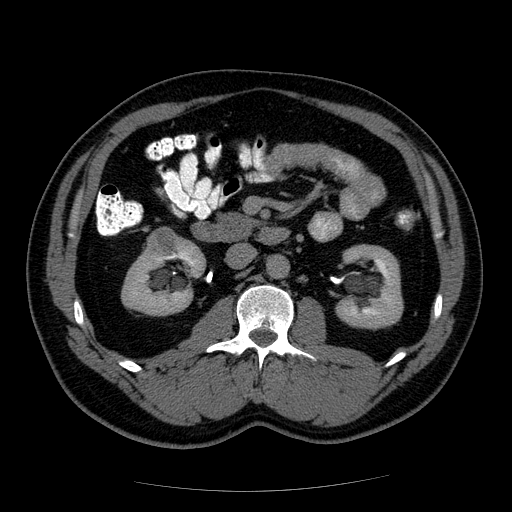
Delayed-phase CT, axial slice, soft-tissue window.
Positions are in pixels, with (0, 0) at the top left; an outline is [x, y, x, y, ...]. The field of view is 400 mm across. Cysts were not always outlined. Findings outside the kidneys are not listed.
The picture shows a mass in the right kidney, 2.7 × 2.5 cm; outline [157, 228, 171, 228, 177, 235, 177, 252, 164, 258, 155, 258, 150, 255, 146, 249, 147, 237]. Right kidney: 7.5 cm in long axis; outline [179, 236, 194, 242, 204, 254, 204, 273, 192, 280, 193, 297, 180, 312, 165, 316, 150, 316, 130, 310, 122, 304, 120, 295, 124, 278, 145, 248, 155, 259, 168, 258, 177, 251]. The picture shows the left kidney, 7.0 × 6.0 cm; outline [366, 244, 379, 246, 391, 252, 396, 258, 403, 308, 396, 323, 375, 329, 357, 328, 343, 323, 335, 314, 335, 304, 341, 298, 336, 294, 345, 296, 349, 293, 345, 284, 341, 283, 341, 276, 353, 271, 360, 272, 362, 278, 371, 276, 378, 281, 381, 281, 379, 273, 369, 269, 373, 265, 371, 260, 367, 262, 366, 267, 353, 262, 342, 263, 343, 252, 352, 246].
The mass in the right kidney proved to be clear cell RCC.